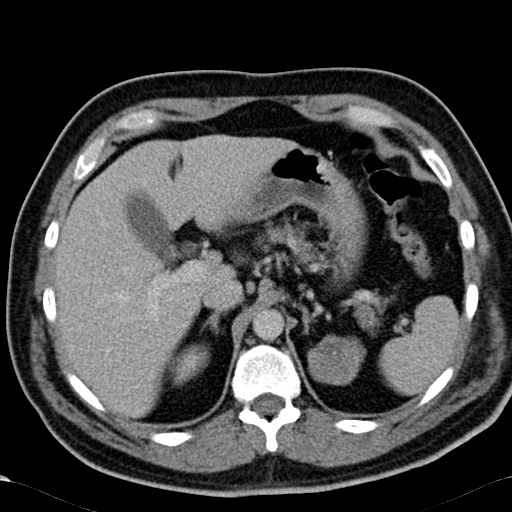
Picture 1: Axial slice of a contrast-enhanced CT, soft-tissue window (W 350, L 50). 354 mm wide.
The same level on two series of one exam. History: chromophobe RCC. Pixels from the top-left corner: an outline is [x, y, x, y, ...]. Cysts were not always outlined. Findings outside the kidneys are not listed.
Right kidney: 3.2 × 1.9 cm, mean 50 HU; outline [197, 345, 203, 346, 206, 349, 208, 355, 205, 366, 189, 380, 180, 383, 175, 383, 174, 381, 174, 369, 177, 358, 181, 351, 184, 349, 191, 346]. The picture shows a mass in the upper pole of the left kidney, 4.2 cm in long axis, mean 45 HU; outline [328, 335, 355, 337, 365, 349, 354, 378, 346, 384, 318, 381, 309, 371, 308, 351].
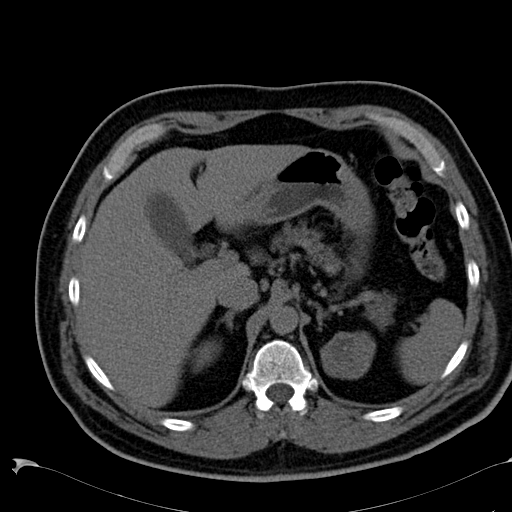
Picture 2: Delayed-phase CT, axial slice, soft-tissue window (W 450, L 110). 379 mm wide.
The picture shows the right kidney, 2.9 × 1.6 cm, averaging 15 HU; outline [213, 339, 220, 342, 221, 349, 213, 361, 199, 371, 194, 371, 192, 369, 191, 361, 192, 352, 203, 341]. A mass in the upper pole of the left kidney is seen (4.4 × 3.7 cm, averaging 35 HU); outline [340, 331, 352, 333, 365, 331, 369, 333, 375, 343, 374, 354, 367, 371, 358, 378, 334, 377, 324, 371, 320, 350].
The mass in the upper pole of the left kidney measures 45 HU on picture 1 and 35 HU on picture 2 (delayed phase).